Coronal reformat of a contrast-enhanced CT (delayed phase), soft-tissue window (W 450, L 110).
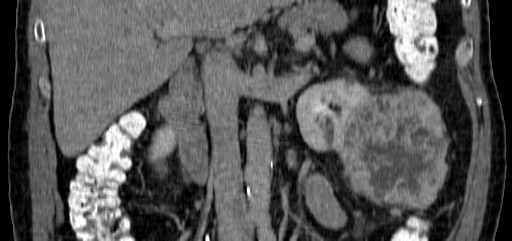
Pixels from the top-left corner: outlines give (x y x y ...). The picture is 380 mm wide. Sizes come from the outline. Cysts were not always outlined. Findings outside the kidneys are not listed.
FINDINGS:
1. Right kidney: 3.9 × 1.8 cm; outline (164 124 168 124 172 126 175 132 175 144 171 153 167 156 164 160 167 169 164 175 161 175 148 157 149 148 156 130).
2. The left kidney is seen; outline (338 77 361 83 369 92 342 116 336 126 329 149 325 151 312 149 300 133 296 115 296 103 302 91 309 85).
3. A tumor in the left kidney is seen (9.6 × 8.7 cm); outline (410 85 425 91 441 109 449 141 445 159 448 165 447 176 434 203 420 212 402 206 375 204 364 196 354 193 343 177 338 154 330 149 336 126 349 107 370 93 399 91).
IMPRESSION: Pathology of the tumor in the left kidney: clear cell renal cell carcinoma.